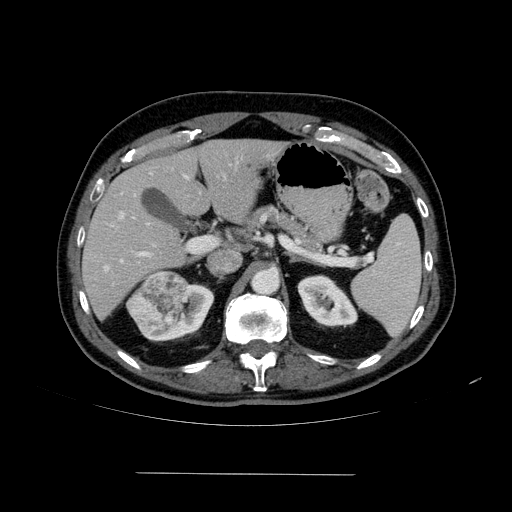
Picture 1: Contrast-enhanced CT, axial slice, soft-tissue window (W 400, L 90).
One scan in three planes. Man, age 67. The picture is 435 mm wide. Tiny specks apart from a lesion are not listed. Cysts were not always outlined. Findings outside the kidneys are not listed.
FINDINGS:
1. The picture shows a tumor in the right kidney, 58 × 43 mm, mean 135 HU.
2. The picture shows the right kidney (part 1 of 2).
3. The right kidney (part 2 of 2) is seen.
4. The left kidney is seen (59 × 36 mm).
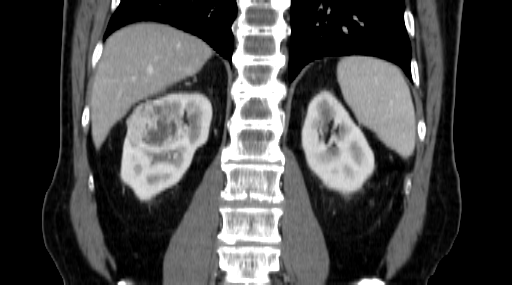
Picture 2: Coronal reformat of a contrast-enhanced CT, soft-tissue window (W 400, L 90).
FINDINGS:
1. A tumor in the right kidney is seen (50 × 40 mm, about 120 HU).
2. The picture shows the right kidney.
3. The left kidney is seen (91 × 55 mm).
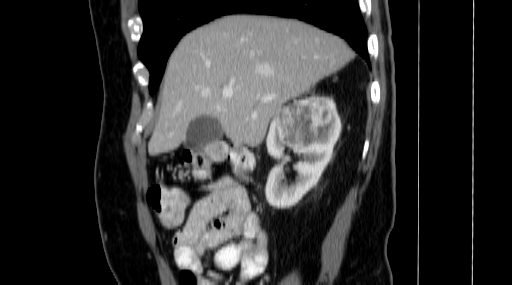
Picture 3: Sagittal reformat of a contrast-enhanced CT, soft-tissue window (W 400, L 90).
FINDINGS:
1. The right kidney (part 1 of 2) is seen.
2. The picture shows the right kidney (part 2 of 2).
3. A tumor in the right kidney is seen (53 × 40 mm, about 115 HU).
Whole tumor in the right kidney: 58 × 43 mm across and 45 mm from top to bottom; volume about 54 mL. Its size fits the recorded stage, pT1b.
IMPRESSION: Pathology of the tumor in the right kidney: clear cell RCC.